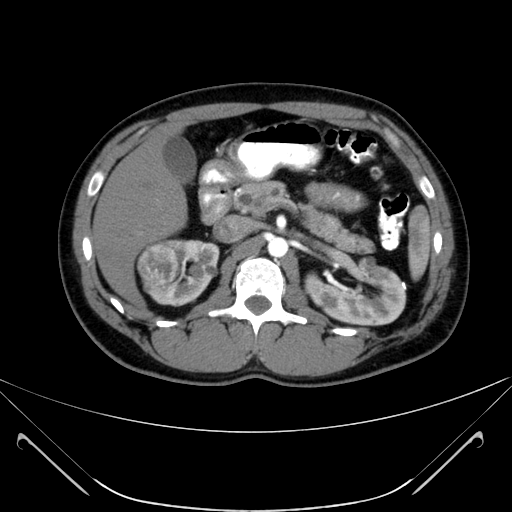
Picture 1: Arterial-phase CT, axial slice, soft-tissue window (W 350, L 50), mean of 3 thin slices.
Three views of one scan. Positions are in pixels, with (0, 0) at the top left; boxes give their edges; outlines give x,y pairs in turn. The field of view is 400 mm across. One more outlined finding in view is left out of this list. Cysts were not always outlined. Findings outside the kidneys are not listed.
- Mass in the upper pole of the right kidney: 41 × 33 mm, mean 75 HU; outline (157,243,167,244,174,249,178,259,177,273,172,281,163,285,152,287,146,292,143,289,142,278,136,267,137,259,147,247)
- Right kidney: outline (199,240,217,245,219,254,216,267,206,265,204,268,206,274,213,276,197,299,175,306,159,303,147,293,152,287,172,281,179,270,180,263,174,249,160,242)
- Right renal cyst: 11 × 8 mm, mean 15 HU; box (left=205, top=266, right=217, bottom=275)
- Left kidney: 81 mm in long axis, mean 90 HU; outline (365,258,367,265,385,267,403,282,404,306,397,318,389,323,345,323,326,315,311,299,304,288,305,277,313,273,325,282,326,277,331,276,353,288,360,284,363,293,372,298,373,294,378,294,378,287,361,282,352,275,359,260)
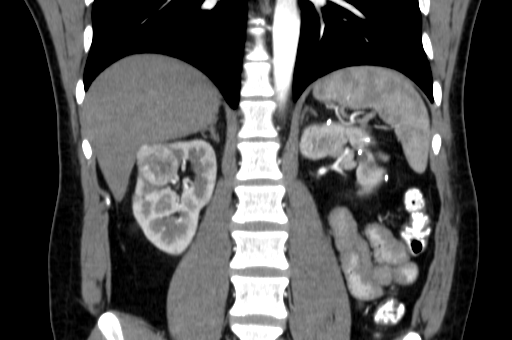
Picture 2: Coronal reformat of a contrast-enhanced CT (arterial phase), soft-tissue window (W 350, L 50).
- Mass in the upper pole of the right kidney: 39 × 34 mm, about 80 HU; outline (149,142,165,143,174,150,179,163,177,179,172,180,169,183,156,184,149,183,139,177,136,163,136,153,138,148)
- Right kidney: outline (204,139,210,144,216,158,213,191,200,212,197,228,191,241,182,252,172,255,149,241,133,216,136,179,138,176,149,184,164,185,177,179,178,174,181,179,185,176,193,178,195,174,189,161,187,161,185,170,181,171,179,158,168,143)
- Left kidney (part 1 of 2): mean 100 HU; outline (329,120,368,130,374,142,369,149,376,164,385,170,386,179,372,191,359,195,356,168,358,158,364,152,358,154,355,150,351,157,325,156,310,159,302,156,300,150,303,129,309,125)
- Left kidney (part 2 of 2): 9 × 4 mm; box (left=377, top=153, right=386, bottom=159)
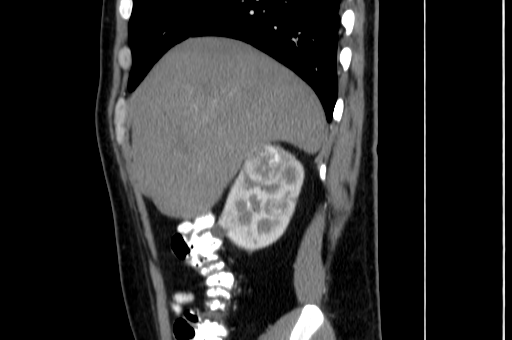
Picture 3: Contrast-enhanced CT (arterial phase), sagittal reformat, soft-tissue window (W 350, L 50).
- Right kidney: outline (278,146,292,153,302,165,303,178,293,214,280,237,267,246,250,251,230,241,226,229,218,220,231,185,242,168,258,185,275,184,281,179,287,163)
- Mass in the upper pole of the right kidney: 35 × 33 mm, averaging 90 HU; outline (266,142,277,146,284,157,286,166,281,179,277,182,258,184,250,179,244,171,243,165,247,153,256,143)
Whole mass in the upper pole of the right kidney: 42 × 33 × 34 mm (long axis, short axis, height); volume about 21 mL.
Tissue diagnosis of the mass in the upper pole of the right kidney: renal cell carcinoma of the clear cell type.